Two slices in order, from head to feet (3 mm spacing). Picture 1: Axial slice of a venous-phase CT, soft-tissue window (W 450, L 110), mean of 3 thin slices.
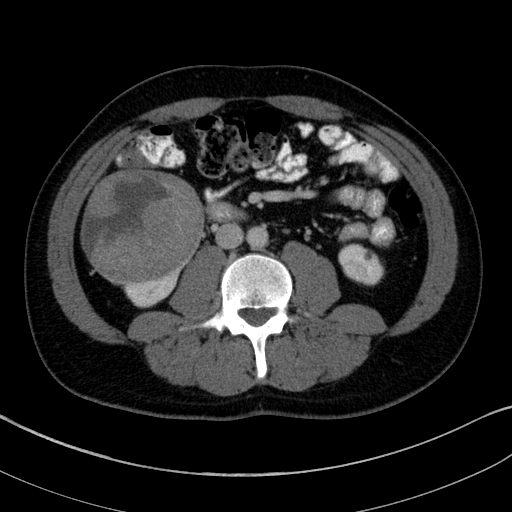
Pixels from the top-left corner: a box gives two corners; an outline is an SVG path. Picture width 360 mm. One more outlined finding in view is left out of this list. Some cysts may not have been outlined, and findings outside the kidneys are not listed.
- Tumor in the right kidney: 90 × 82 mm, about 65 HU; outline M148 170L171 174L187 182L203 207V236L185 265L157 281L121 285L111 283L93 268L83 250L80 235L88 198L102 177L118 171Z
- Right kidney: about 170 HU; outline M182 267L170 295L149 307L135 306L122 288L128 284L157 282Z
- Left kidney: 36 mm in long axis, mean 170 HU; outline M349 244H358L378 255L384 269L380 282L373 285L358 283L346 276L338 259V254L341 247Z
- Cyst in the lower pole of the left kidney: 6 × 6 mm; box x1=364 y1=252 x2=371 y2=259
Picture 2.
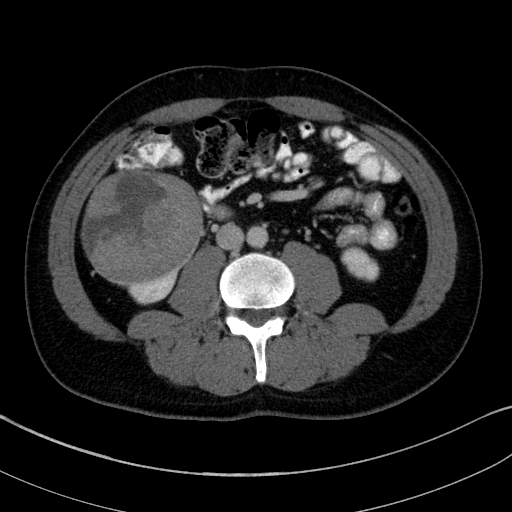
- Tumor in the right kidney: 90 × 83 mm, averaging 65 HU; outline M135 171L168 174L186 181L201 206L203 234L189 259L180 267L146 283L122 286L97 273L86 255L81 238L86 205L97 183L110 175Z
- Right kidney: mean 180 HU; outline M180 268L171 292L157 302L145 305L136 303L125 287L154 282Z
- Left kidney: 31 × 19 mm, mean 160 HU; outline M350 247H357L365 251L377 262L379 268L378 276L373 281H367L352 275L341 261V255L343 251Z
Tissue diagnosis of the tumor in the right kidney: chromophobe RCC.